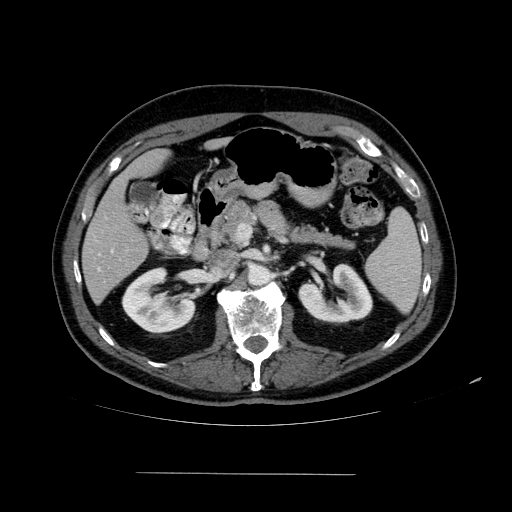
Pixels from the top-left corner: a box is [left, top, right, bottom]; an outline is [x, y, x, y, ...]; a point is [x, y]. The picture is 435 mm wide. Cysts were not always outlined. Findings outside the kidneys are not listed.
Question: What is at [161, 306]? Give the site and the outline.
Answer: Right kidney (part 1 of 2), 63 mm in long axis; outline [164, 268, 167, 280, 158, 285, 160, 289, 156, 292, 168, 290, 171, 296, 190, 292, 195, 306, 192, 318, 184, 326, 159, 333, 147, 331, 132, 321, 123, 308, 122, 298, 126, 287, 148, 270].
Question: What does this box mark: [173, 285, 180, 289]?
Answer: Right kidney (part 2 of 2), 6 mm in long axis.
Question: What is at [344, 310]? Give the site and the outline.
Answer: Left kidney; outline [338, 265, 350, 266, 365, 284, 372, 299, 370, 311, 362, 318, 341, 322, 313, 317, 298, 296, 300, 287, 305, 283, 314, 283, 326, 299, 335, 302, 338, 298, 344, 298, 346, 293, 333, 282, 332, 273].
Contrast-enhanced CT, axial slice, soft-tissue window (W 400, L 90).